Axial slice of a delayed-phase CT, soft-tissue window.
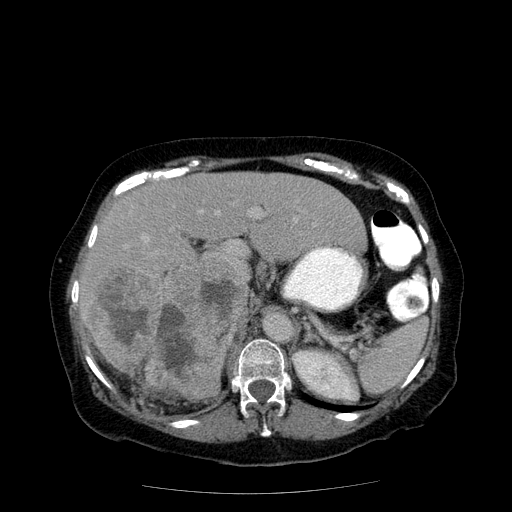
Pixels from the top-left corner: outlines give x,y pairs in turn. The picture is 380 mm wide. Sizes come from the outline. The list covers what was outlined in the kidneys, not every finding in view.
[{"finding": "tumor in the right kidney", "details": "120 × 100 mm", "outline": "(206,254,223,257,246,277,248,293,245,322,235,331,226,352,219,390,213,396,197,401,161,397,147,385,142,369,127,364,123,351,115,343,97,338,91,318,93,310,104,292,130,277,162,277)"}, {"finding": "left kidney", "details": "58 × 34 mm", "outline": "(316,349,340,356,351,368,358,387,358,398,353,401,331,399,314,394,298,377,293,364,293,355,299,350)"}]
Pathology of the tumor in the right kidney: renal cell carcinoma of the clear cell type.